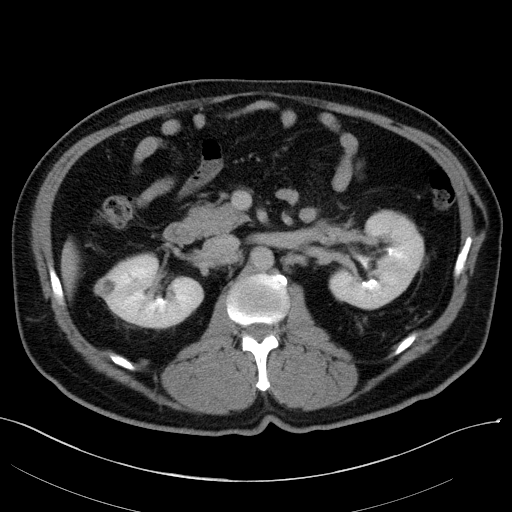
Delayed-phase CT, axial slice, soft-tissue window.
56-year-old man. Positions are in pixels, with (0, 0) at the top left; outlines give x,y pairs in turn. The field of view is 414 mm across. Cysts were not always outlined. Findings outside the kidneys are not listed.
[{"finding": "right kidney", "details": "8.6 × 6.2 cm", "outline": "(152,252,160,264,165,263,164,268,168,275,188,276,198,281,203,290,203,298,193,313,174,326,160,329,136,326,109,310,102,298,113,292,116,283,108,277,100,277,126,257)"}, {"finding": "left kidney", "details": "8.9 × 6.4 cm", "outline": "(374,212,401,212,413,220,424,245,422,262,408,287,395,299,369,310,336,300,328,287,328,280,340,266,337,260,340,251,349,252,345,242,352,230,362,230,365,220)"}]